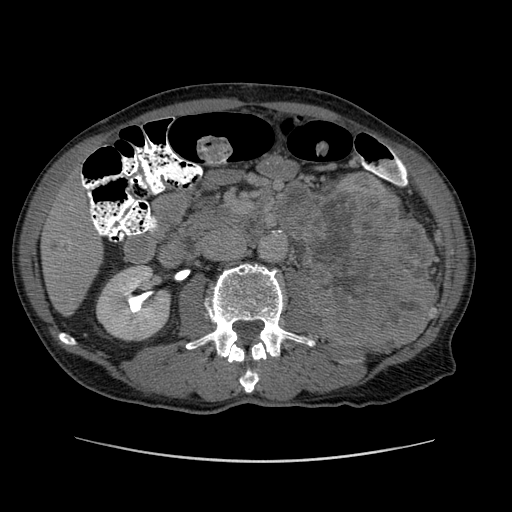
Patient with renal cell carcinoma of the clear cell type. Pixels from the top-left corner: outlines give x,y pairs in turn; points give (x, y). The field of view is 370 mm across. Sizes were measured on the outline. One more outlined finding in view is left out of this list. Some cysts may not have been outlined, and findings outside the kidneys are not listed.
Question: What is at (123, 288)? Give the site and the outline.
Answer: Right kidney, 57 mm in long axis; outline (146,266,151,268,161,281,156,288,165,289,169,293,168,317,163,327,151,336,142,340,123,340,105,330,97,317,95,307,104,285,113,275,130,267).
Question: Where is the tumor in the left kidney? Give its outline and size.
Answer: Outline (363,172,374,176,399,196,401,199,402,210,422,224,435,251,430,272,437,289,437,298,433,305,431,319,415,340,390,351,375,353,365,352,354,346,339,345,327,338,323,331,320,318,310,310,306,299,306,271,301,266,300,254,295,243,279,227,274,212,276,195,287,184,299,180,303,181,312,189,318,189,323,185,337,182,347,174), 146 mm in long axis.
Axial slice of a contrast-enhanced CT (delayed phase), soft-tissue window.